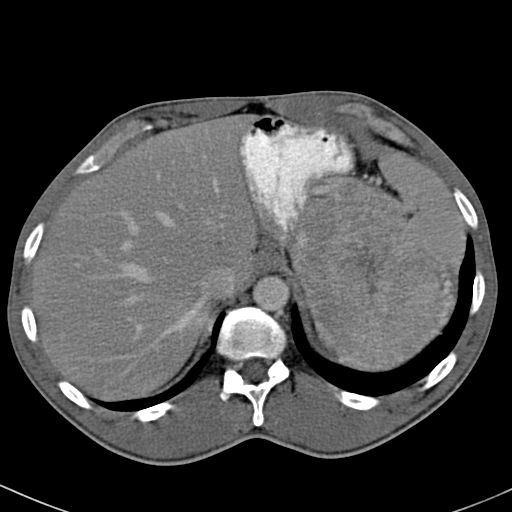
Picture 1: Contrast-enhanced CT, axial slice, soft-tissue window (W 450, L 110).
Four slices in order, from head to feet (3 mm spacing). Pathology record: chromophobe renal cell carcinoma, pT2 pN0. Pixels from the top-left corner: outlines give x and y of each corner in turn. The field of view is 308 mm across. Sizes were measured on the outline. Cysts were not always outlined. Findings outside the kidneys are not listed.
Region outlined for the mass in the left kidney: <outline>341 178 357 178 397 198 410 221 412 236 419 246 455 270 455 297 448 319 439 333 412 357 388 369 361 369 335 359 318 337 303 301 290 257 300 214 309 198 322 195 330 184</outline>.
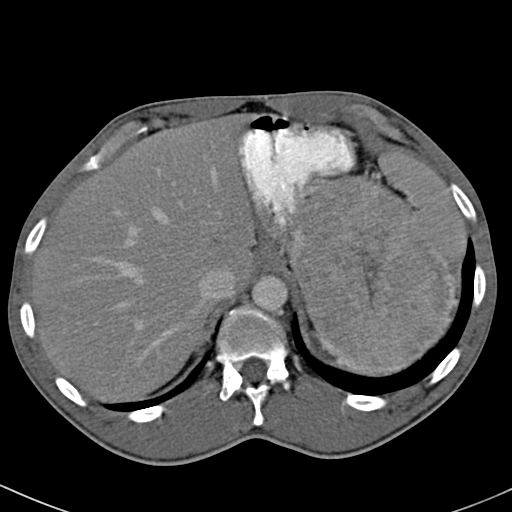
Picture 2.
The picture shows the region outlined for the mass in the left kidney, <outline>346 176 362 176 382 184 403 198 409 210 413 213 415 230 429 247 454 263 459 273 458 303 444 334 413 362 387 374 354 372 335 364 332 355 319 345 315 337 312 320 305 309 289 261 287 250 292 242 295 214 305 198 319 184</outline>.
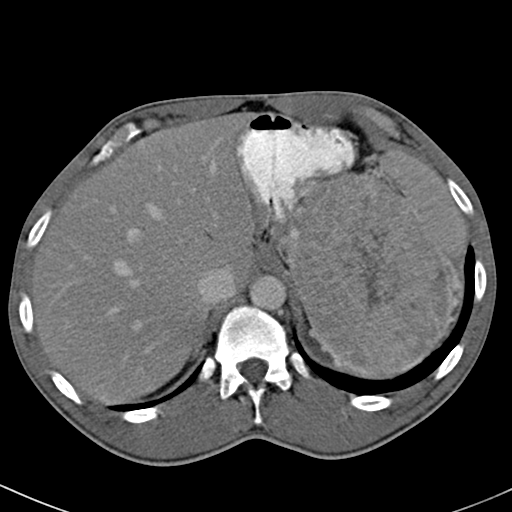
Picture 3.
Region outlined for the mass in the left kidney: <outline>349 172 370 174 383 179 408 198 417 212 425 237 434 246 460 264 463 280 461 298 448 334 419 363 392 377 367 378 334 368 331 358 323 352 313 338 285 253 294 209 309 187 315 182 328 181</outline>.
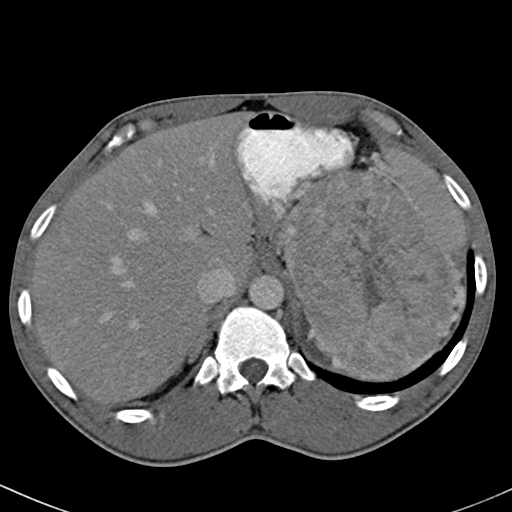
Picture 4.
The region outlined for the mass in the left kidney is seen; <outline>346 169 369 171 393 182 413 201 422 217 429 236 439 246 463 263 464 268 464 303 454 314 448 339 418 367 395 379 359 379 333 369 328 358 319 353 309 337 309 324 301 304 294 292 284 257 285 232 289 212 302 196 304 188 309 183 321 181</outline>.